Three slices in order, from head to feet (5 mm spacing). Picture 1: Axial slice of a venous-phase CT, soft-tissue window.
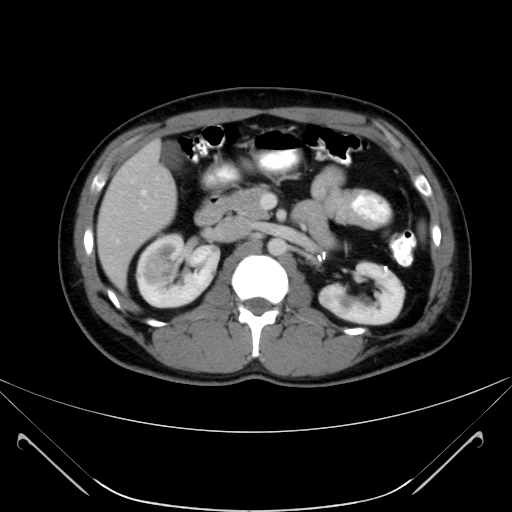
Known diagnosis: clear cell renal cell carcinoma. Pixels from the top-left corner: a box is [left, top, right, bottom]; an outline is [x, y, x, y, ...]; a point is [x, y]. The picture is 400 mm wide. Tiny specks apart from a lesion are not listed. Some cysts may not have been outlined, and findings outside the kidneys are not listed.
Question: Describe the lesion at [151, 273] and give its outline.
Answer: Right renal mass, 30 × 26 mm; outline [166, 249, 167, 251, 166, 254, 176, 267, 176, 273, 173, 279, 167, 283, 157, 285, 151, 284, 146, 281, 143, 275, 143, 268, 147, 256, 152, 253].
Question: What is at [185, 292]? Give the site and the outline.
Answer: Right kidney, 72 × 58 mm; outline [177, 232, 185, 241, 197, 237, 205, 243, 215, 245, 211, 249, 212, 252, 217, 251, 218, 246, 220, 255, 215, 275, 196, 299, 179, 307, 160, 308, 147, 303, 139, 294, 135, 278, 140, 252, 157, 237].
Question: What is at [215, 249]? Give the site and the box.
Answer: Outer part of the right renal cyst (no. 1), 6 × 4 mm; box [211, 246, 217, 251].
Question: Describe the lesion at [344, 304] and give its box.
Answer: Edge of the left renal cyst, 8 × 7 mm; box [341, 299, 350, 308].
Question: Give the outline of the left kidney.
Answer: Outline [361, 261, 384, 266, 399, 278, 404, 289, 403, 302, 396, 318, 381, 324, 354, 323, 342, 319, 320, 304, 319, 293, 325, 285, 339, 282, 348, 283, 349, 293, 363, 294, 372, 298, 372, 280, 357, 283, 347, 272], 68 mm in long axis.
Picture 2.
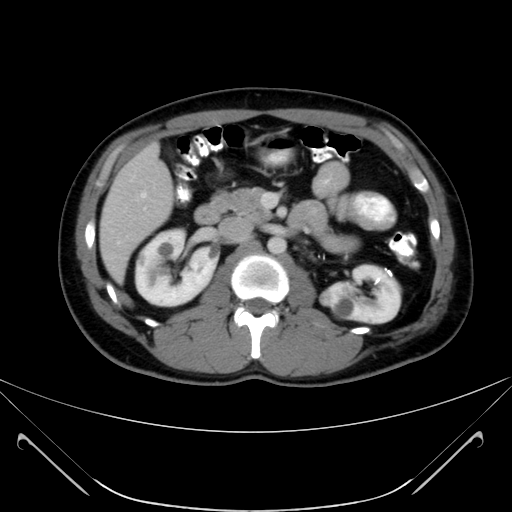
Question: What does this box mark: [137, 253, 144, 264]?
Answer: Right renal cyst (no. 2), 10 mm in long axis.
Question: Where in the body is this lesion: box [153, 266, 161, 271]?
Answer: Edge of the right renal mass (part 1 of 2), 7 mm in long axis.
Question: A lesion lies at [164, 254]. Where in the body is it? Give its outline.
Answer: Edge of the right renal mass (part 2 of 2), 13 mm in long axis; outline [162, 243, 169, 243, 173, 248, 172, 252, 167, 256, 162, 256, 157, 251, 158, 247].
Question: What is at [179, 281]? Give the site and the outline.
Answer: Right kidney, 71 × 60 mm; outline [184, 228, 187, 238, 195, 235, 201, 241, 193, 250, 208, 245, 209, 258, 219, 255, 213, 275, 199, 295, 183, 304, 172, 307, 151, 304, 137, 293, 135, 287, 136, 259, 140, 265, 145, 261, 144, 254, 138, 253, 158, 232].
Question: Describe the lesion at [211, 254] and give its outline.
Answer: Right renal cyst (no. 1), 13 × 9 mm; outline [217, 244, 219, 246, 220, 249, 219, 254, 213, 258, 210, 258, 208, 255, 210, 245].
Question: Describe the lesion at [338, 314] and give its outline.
Answer: Left renal cyst, 19 × 16 mm; outline [343, 297, 347, 297, 353, 303, 352, 312, 347, 318, 338, 319, 334, 317, 332, 312, 333, 306, 337, 300].
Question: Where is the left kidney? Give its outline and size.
Answer: Outline [365, 263, 379, 266, 394, 276, 402, 291, 396, 317, 385, 323, 373, 324, 346, 319, 354, 308, 353, 301, 347, 297, 337, 300, 331, 310, 321, 304, 320, 295, 331, 284, 349, 278, 346, 272], 66 mm in long axis.
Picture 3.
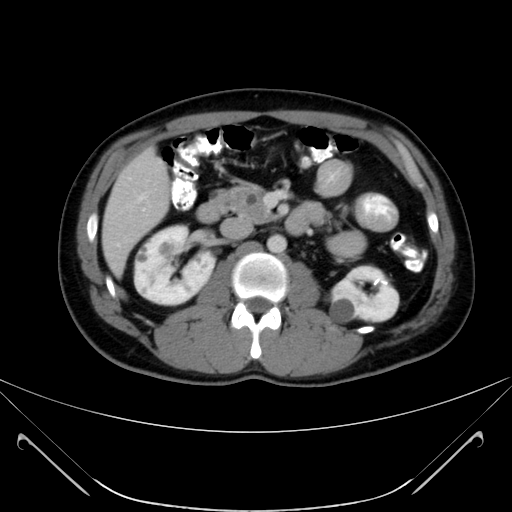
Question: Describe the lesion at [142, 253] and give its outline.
Answer: Right renal cyst (no. 2), 13 × 10 mm; outline [140, 246, 142, 246, 146, 248, 145, 252, 147, 258, 145, 261, 141, 262, 135, 260, 135, 256].
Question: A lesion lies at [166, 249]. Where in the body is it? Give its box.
Answer: Outer part of the right renal mass, 8 × 7 mm; box [160, 243, 169, 252].
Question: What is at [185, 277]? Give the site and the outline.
Answer: Right kidney, 68 × 61 mm; outline [182, 224, 194, 232, 209, 249, 210, 255, 216, 257, 215, 264, 209, 279, 196, 295, 178, 305, 160, 305, 143, 298, 136, 292, 133, 283, 134, 259, 141, 263, 147, 260, 147, 248, 142, 244, 158, 230].
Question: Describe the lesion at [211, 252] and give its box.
Answer: Right renal cyst (no. 1), 9 × 8 mm; box [209, 247, 220, 256].
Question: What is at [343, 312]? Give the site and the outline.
Answer: Left renal cyst, 22 mm in long axis; outline [347, 298, 352, 301, 354, 306, 353, 319, 344, 323, 333, 322, 329, 315, 329, 309, 331, 302, 334, 300].
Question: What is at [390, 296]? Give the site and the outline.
Answer: Left kidney, 56 × 45 mm; outline [360, 265, 370, 265, 389, 277, 396, 289, 399, 302, 393, 317, 382, 322, 369, 323, 353, 319, 355, 306, 347, 297, 330, 302, 330, 289, 351, 268].